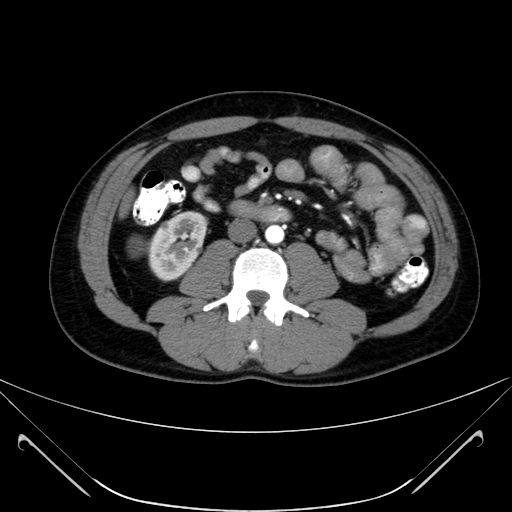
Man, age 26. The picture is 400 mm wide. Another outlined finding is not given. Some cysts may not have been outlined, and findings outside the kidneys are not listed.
- Right renal cyst: 1.8 cm in long axis
- Right kidney: 6.1 × 3.9 cm
Axial slice of an arterial-phase CT, soft-tissue window (W 350, L 50), mean of 3 thin slices.